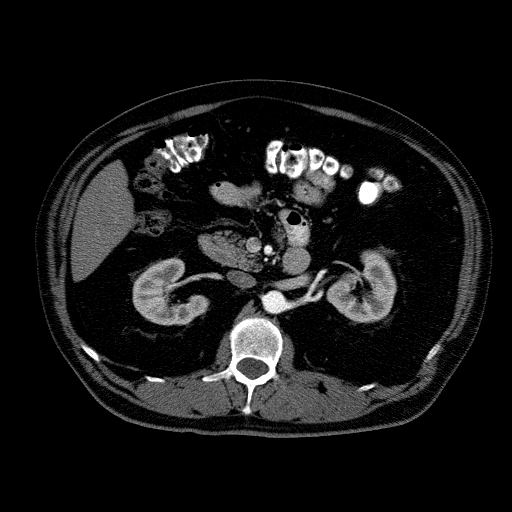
Contrast-enhanced CT, axial slice, soft-tissue window (W 400, L 90).
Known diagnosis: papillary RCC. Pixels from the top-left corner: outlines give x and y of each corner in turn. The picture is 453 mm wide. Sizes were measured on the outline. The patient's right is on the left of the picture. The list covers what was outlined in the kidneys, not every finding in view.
- Right kidney: 70 mm in long axis, about 110 HU; <outline>165 259 180 259 184 264 184 270 178 281 180 285 167 295 169 305 186 303 192 295 200 295 208 298 208 308 187 324 154 323 142 316 134 306 134 282 151 265</outline>
- Left kidney: 66 × 59 mm; <outline>375 250 384 255 390 267 396 291 386 316 371 322 357 322 338 312 327 300 326 293 343 273 352 271 353 268 363 270 362 253</outline>